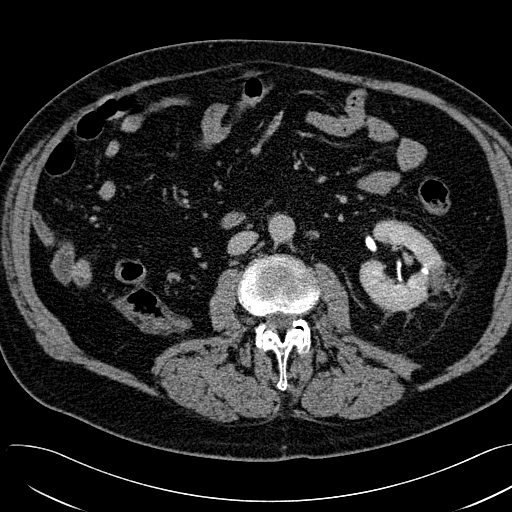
Picture 1: Delayed-phase CT, axial slice, soft-tissue window (W 350, L 50).
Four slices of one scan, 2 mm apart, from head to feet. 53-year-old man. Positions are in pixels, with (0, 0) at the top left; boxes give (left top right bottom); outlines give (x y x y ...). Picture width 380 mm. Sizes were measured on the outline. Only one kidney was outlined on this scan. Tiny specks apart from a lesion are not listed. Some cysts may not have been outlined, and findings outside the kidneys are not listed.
- Left kidney (part 1 of 2): box (371 244 377 253)
- Left kidney (part 2 of 2): outline (383 220 405 222 420 232 433 244 444 263 444 267 428 271 426 300 407 311 383 309 371 299 360 281 360 269 365 262 373 259 385 265 385 273 394 279 396 261 401 259 403 251 411 254 404 248 392 251 390 245 375 241 374 227)
- Mass in the left kidney: 21 × 17 mm; outline (435 268 443 268 448 286 435 294 433 293 432 288 427 287 426 285 427 275 430 270)
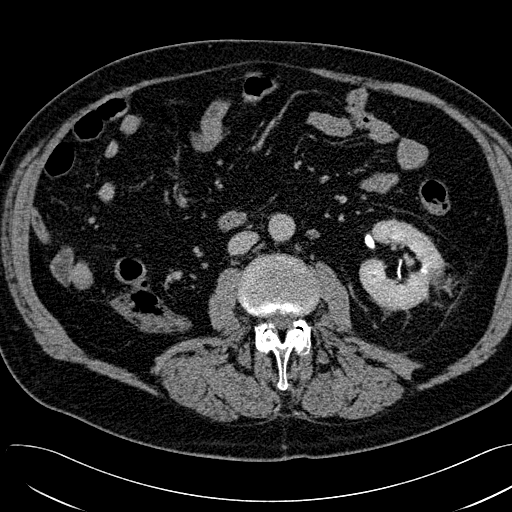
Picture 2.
- Left kidney: outline (394 219 411 224 432 240 445 263 444 268 429 273 426 298 408 309 390 310 373 300 360 280 359 270 366 260 375 258 383 260 387 276 394 279 398 259 405 254 412 258 415 256 405 247 398 246 392 250 389 246 374 242 372 230 379 221)
- Mass in the left kidney: 20 × 14 mm; outline (436 269 443 269 445 280 450 280 450 288 448 289 443 287 437 290 434 285 429 284 428 277 429 273)
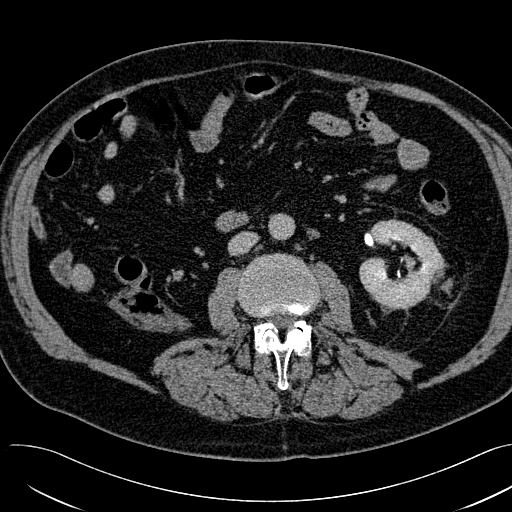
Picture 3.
- Left kidney: outline (382 220 404 221 433 238 445 263 444 270 438 268 431 275 426 297 406 309 390 309 381 306 366 290 360 279 360 266 367 259 375 257 385 260 387 276 394 279 397 269 403 277 408 272 404 262 400 263 400 257 405 255 416 257 409 248 397 243 393 250 388 246 378 243 372 248 371 230 376 222)
- Mass in the left kidney (part 1 of 2): 14 mm in long axis; outline (438 269 443 269 443 278 437 283 431 284 431 275)
- Mass in the left kidney (part 2 of 2): 8 × 5 mm; box (443 280 451 290)
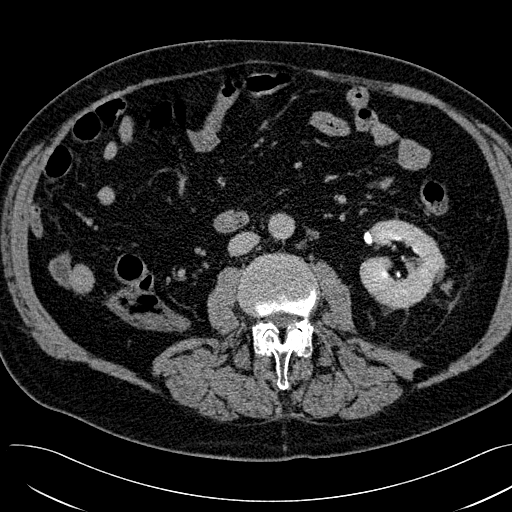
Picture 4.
- Left kidney: 68 × 63 mm; outline (397 219 417 226 435 239 446 266 444 270 436 272 429 292 406 308 391 308 380 303 361 280 360 267 368 258 388 257 392 264 389 274 394 278 395 271 399 271 404 278 407 270 401 256 416 256 410 248 396 241 392 242 395 246 394 250 386 245 375 248 371 228 379 221)
- Edge of the mass in the left kidney (part 1 of 2): 10 × 6 mm; box (434 270 443 282)
- Edge of the mass in the left kidney (part 2 of 2): 8 × 5 mm; box (443 281 451 290)